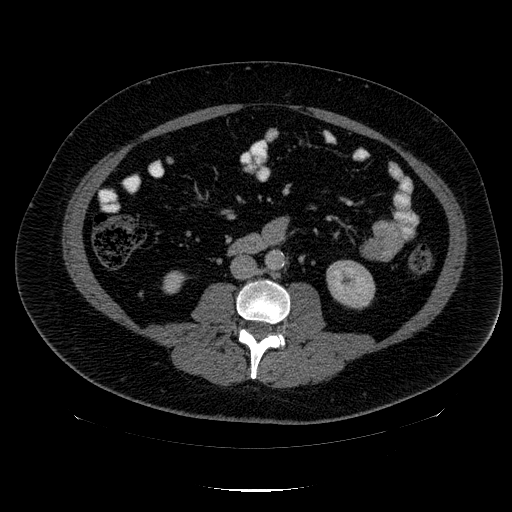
Picture 1: Contrast-enhanced CT, axial slice, soft-tissue window (W 450, L 110).
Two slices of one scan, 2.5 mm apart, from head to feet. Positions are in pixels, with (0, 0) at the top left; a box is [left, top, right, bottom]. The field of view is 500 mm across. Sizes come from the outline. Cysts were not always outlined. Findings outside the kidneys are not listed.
The picture shows the right kidney, 27 mm in long axis, mean 110 HU; box [161, 270, 186, 294]. The picture shows the left kidney, 55 × 44 mm, averaging 135 HU; box [326, 260, 375, 309].
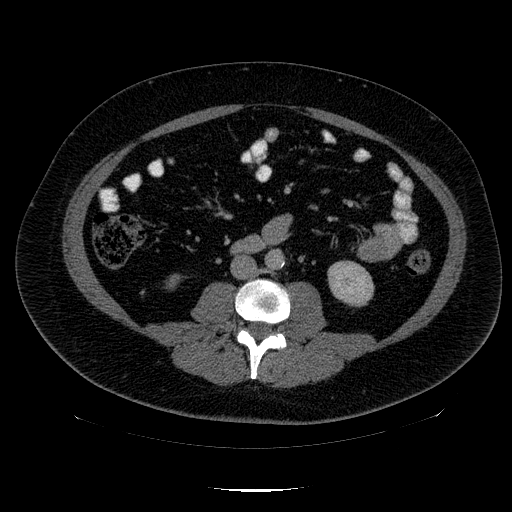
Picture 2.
The right kidney is seen (19 × 12 mm, about 45 HU); box [165, 274, 180, 289]. The left kidney is seen (52 × 42 mm, about 140 HU); box [327, 260, 374, 306].